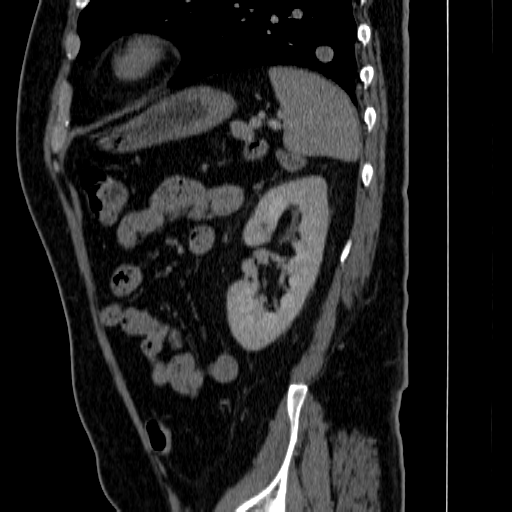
Contrast-enhanced CT (venous phase), sagittal reformat, soft-tissue window (W 450, L 110).
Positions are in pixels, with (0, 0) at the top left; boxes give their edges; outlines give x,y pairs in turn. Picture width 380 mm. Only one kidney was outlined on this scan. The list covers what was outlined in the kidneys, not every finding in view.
- Left kidney (part 1 of 2): 5 × 3 mm; box (left=263, top=278, right=266, bottom=284)
- Left kidney (part 2 of 2): outline (319,175,326,183,329,219,315,281,303,306,284,333,262,349,245,349,236,341,229,328,226,295,228,286,246,274,247,261,255,249,245,244,243,239,247,221,260,197,269,189,295,178)